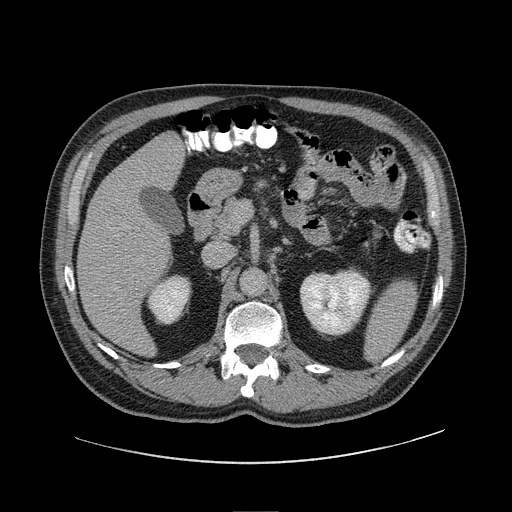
Picture 1: Contrast-enhanced CT (delayed phase), axial slice, soft-tissue window (W 400, L 50).
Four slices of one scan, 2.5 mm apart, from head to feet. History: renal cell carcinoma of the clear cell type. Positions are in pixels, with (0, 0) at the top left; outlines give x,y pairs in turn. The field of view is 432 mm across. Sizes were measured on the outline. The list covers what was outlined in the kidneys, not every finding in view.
Right kidney: 46 × 33 mm, mean 135 HU; outline (178,275,187,277,191,291,182,314,172,323,158,323,148,307,147,301,149,293,156,284,168,276). The left kidney is seen (63 mm in long axis, about 145 HU); outline (355,268,371,286,370,297,359,321,352,330,339,335,316,331,300,303,300,285,303,280,314,272,331,275,340,270).
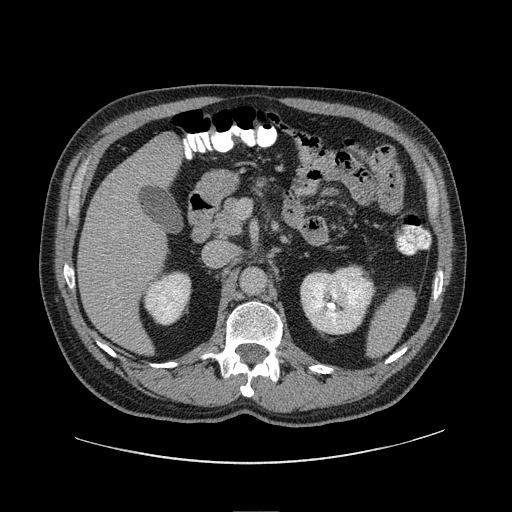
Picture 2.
Right kidney: 50 mm in long axis, about 140 HU; outline (178,270,187,273,191,282,191,291,182,314,170,324,155,323,143,303,143,296,148,284,167,272). Left kidney: 66 mm in long axis, about 145 HU; outline (353,264,362,267,363,276,371,278,375,290,362,323,355,331,342,334,330,334,316,330,305,316,300,302,300,284,305,276,323,270,331,273,337,268).
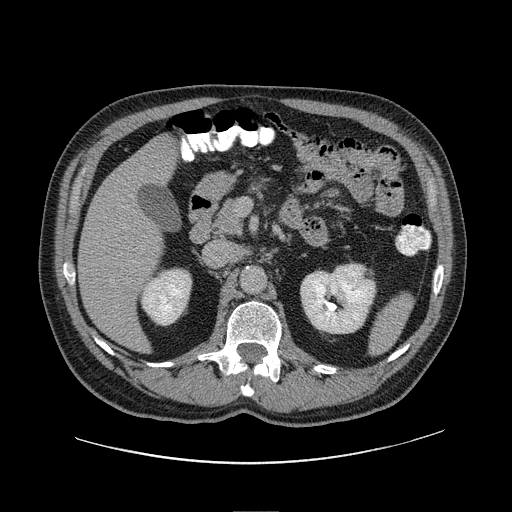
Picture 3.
The picture shows the right kidney, 54 × 41 mm, mean 145 HU; outline (175,267,187,269,192,281,187,307,175,322,167,325,156,324,140,304,140,295,145,284,163,269). The left kidney is seen (68 × 64 mm, about 150 HU); outline (350,262,363,264,367,268,363,272,364,277,373,277,376,292,363,326,347,333,329,333,316,329,309,322,301,305,300,285,303,277,316,270,331,272,338,265).
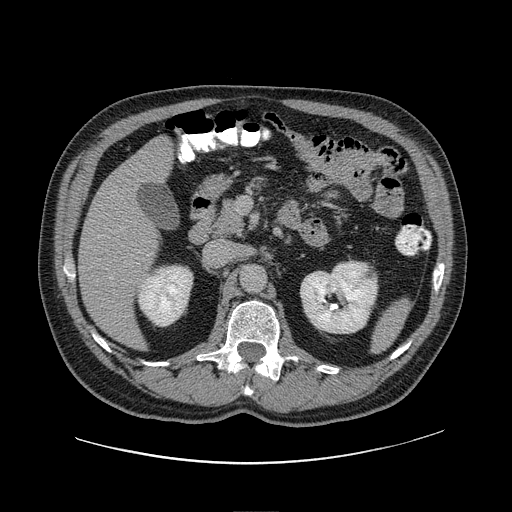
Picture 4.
The right kidney is seen (57 × 45 mm, about 150 HU); outline (159,266,187,266,192,272,193,282,185,312,169,325,155,325,140,309,137,296,140,284). The left kidney is seen (71 mm in long axis, mean 145 HU); outline (343,261,367,262,377,276,378,289,366,324,350,333,318,330,303,311,300,285,303,278,317,270,330,271).